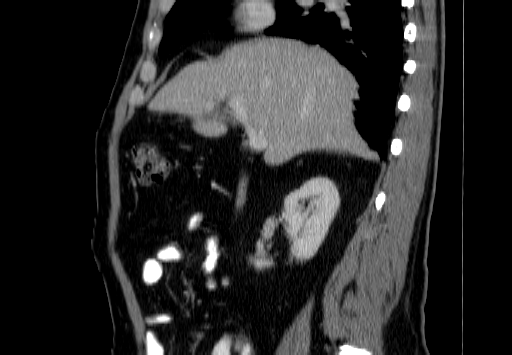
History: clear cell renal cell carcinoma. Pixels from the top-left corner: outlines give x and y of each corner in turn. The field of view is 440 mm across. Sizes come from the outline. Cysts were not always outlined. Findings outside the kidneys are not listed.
FINDINGS:
1. The right kidney (part 1 of 2) is seen (2.1 cm in long axis); <outline>256 253 265 253 272 258 273 263 270 266 268 267 264 267 263 269 260 270 257 269 250 259 251 256</outline>.
2. The picture shows the right kidney (part 2 of 2), <outline>321 175 333 181 337 187 339 208 317 251 306 261 297 261 290 252 289 239 282 224 275 227 270 237 270 233 279 217 285 195 310 178</outline>.
Sagittal reformat of a contrast-enhanced CT (venous phase), soft-tissue window.